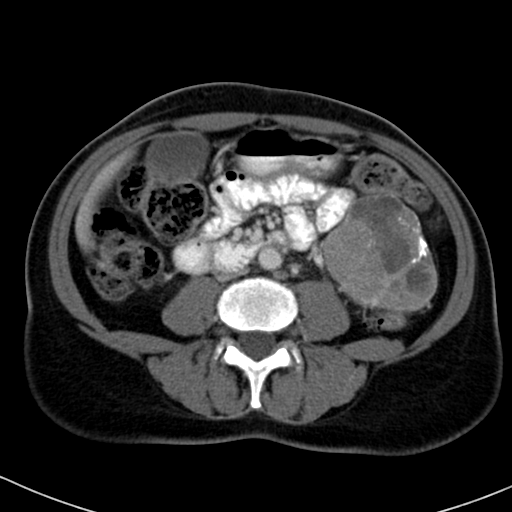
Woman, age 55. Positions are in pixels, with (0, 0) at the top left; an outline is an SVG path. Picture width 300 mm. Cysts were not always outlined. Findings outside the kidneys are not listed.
FINDINGS: The picture shows a left renal mass, 7.6 × 6.2 cm, averaging 85 HU; outline M387 194L398 198L414 211L437 272V288L423 309L404 312L360 305L340 291L326 269L322 240L341 222L348 208L357 198Z.
IMPRESSION: The left renal mass proved to be papillary RCC.
Contrast-enhanced CT (venous phase), axial slice, soft-tissue window (W 450, L 110).